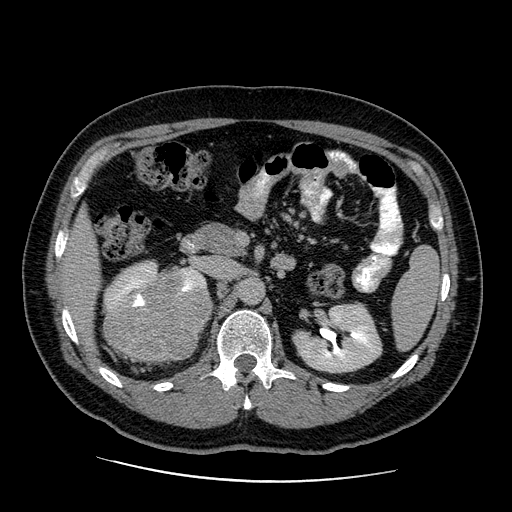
Picture 1: Axial slice of a delayed-phase CT, soft-tissue window (W 360, L 60).
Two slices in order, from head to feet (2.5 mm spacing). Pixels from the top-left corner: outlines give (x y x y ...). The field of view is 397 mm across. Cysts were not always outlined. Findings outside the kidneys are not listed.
- Right kidney (part 1 of 2): about 130 HU; outline (146 259 157 261 160 272 157 277 122 294 112 307 104 309 104 289 121 269)
- Right kidney (part 2 of 2): outline (188 266 204 277 206 281 207 289 195 280 191 276 175 267 169 268 171 267 186 267)
- Region outlined for the mass in the right kidney: outline (174 268 182 271 208 290 212 302 211 314 199 334 195 349 187 358 157 364 134 361 118 354 104 339 104 309 112 307 123 294 153 280 164 269)
- Left kidney: 72 mm in long axis; outline (342 304 364 305 381 342 380 356 362 368 340 373 314 369 306 365 291 339 294 330 303 329 312 335 318 336 318 320 331 307)
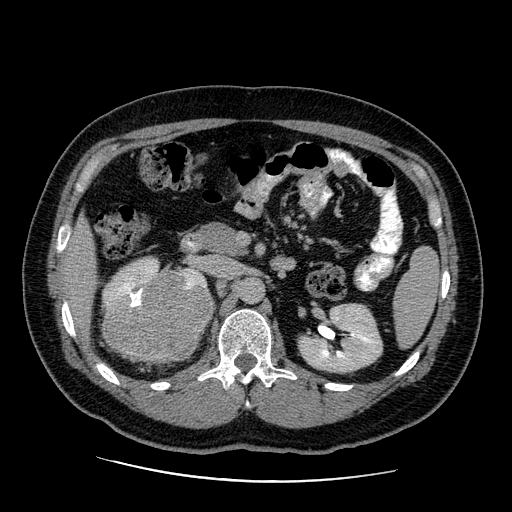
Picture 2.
- Right kidney (part 1 of 2): mean 130 HU; outline (151 254 158 257 161 268 170 266 151 279 119 294 110 305 102 305 104 283 119 267 132 259)
- Right kidney (part 2 of 2): outline (175 267 188 267 197 271 205 277 207 287 189 272)
- Region outlined for the mass in the right kidney: outline (163 269 189 272 208 288 215 306 212 317 190 358 158 365 133 362 112 351 105 344 101 329 102 306 110 305 120 294 152 279)
- Left kidney: 67 × 55 mm, about 150 HU; outline (357 303 366 306 382 341 380 357 366 367 344 373 312 368 299 351 298 335 307 332 316 333 321 319 328 317 329 311 336 306)
Pathology of the mass in the right kidney: renal cell carcinoma of the clear cell type.